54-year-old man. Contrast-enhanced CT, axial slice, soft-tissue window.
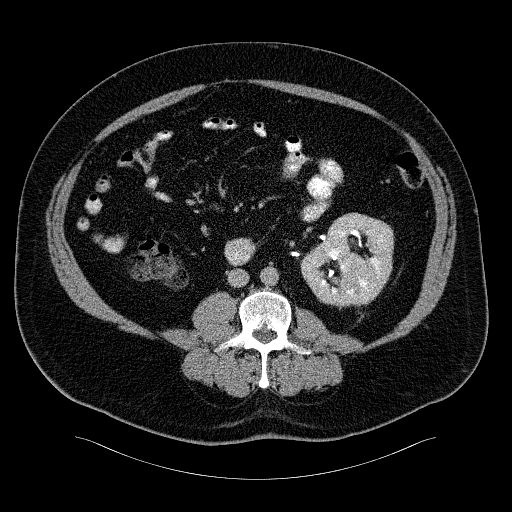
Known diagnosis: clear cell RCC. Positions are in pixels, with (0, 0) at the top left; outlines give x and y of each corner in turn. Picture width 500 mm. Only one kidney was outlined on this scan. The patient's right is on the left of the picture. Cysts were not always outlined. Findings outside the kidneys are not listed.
- Left kidney: 101 × 78 mm; <outline>353 212 364 214 388 224 392 229 392 268 388 279 375 299 366 304 340 307 321 302 303 278 300 263 305 254 321 242 337 217</outline>